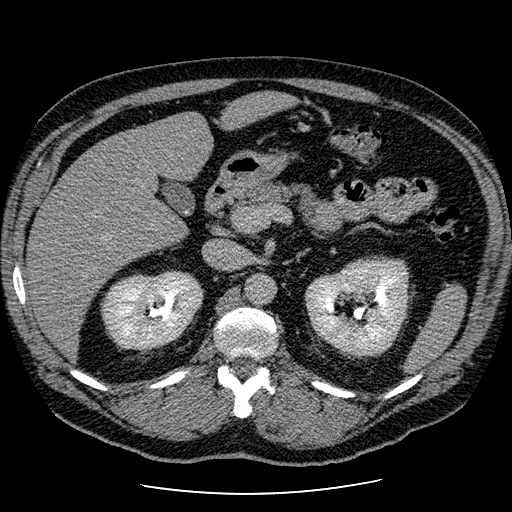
Picture 1: Axial slice of a delayed-phase CT, soft-tissue window (W 360, L 60).
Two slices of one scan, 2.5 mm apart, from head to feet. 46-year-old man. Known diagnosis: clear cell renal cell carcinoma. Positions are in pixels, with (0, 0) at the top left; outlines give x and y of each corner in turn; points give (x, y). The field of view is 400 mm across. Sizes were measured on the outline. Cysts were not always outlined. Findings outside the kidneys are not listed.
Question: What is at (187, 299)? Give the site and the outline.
Answer: Right kidney, 8.3 × 6.2 cm; <outline>172 270 187 273 198 280 203 290 202 303 192 321 177 339 160 347 136 349 118 347 109 337 102 318 101 302 110 286 119 279 136 274 156 276</outline>.
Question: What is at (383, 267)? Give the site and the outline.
Answer: Left kidney, 8.9 cm in long axis; <outline>387 257 400 259 405 262 408 273 407 308 396 339 391 347 375 356 357 357 340 352 317 336 310 323 304 299 306 289 311 282 320 276 337 272 349 262 358 259</outline>.
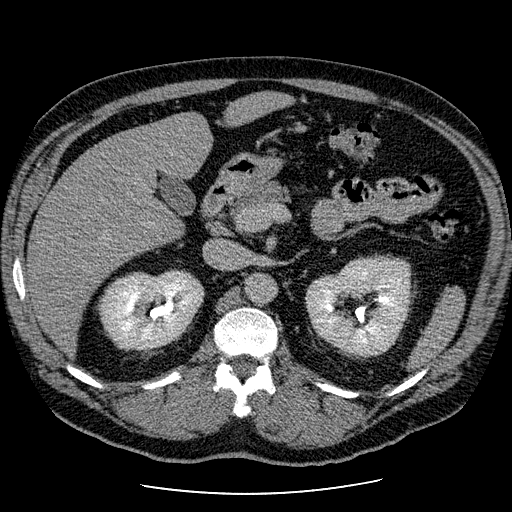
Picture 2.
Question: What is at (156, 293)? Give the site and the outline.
Answer: Right kidney, 8.6 cm in long axis; <outline>174 269 188 272 199 279 204 289 203 301 191 323 177 340 152 349 126 350 116 347 106 334 97 306 104 289 114 278 138 271 156 276</outline>.
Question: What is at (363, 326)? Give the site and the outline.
Answer: Left kidney, 9.1 × 7.6 cm; <outline>377 254 405 259 411 268 410 304 407 317 392 347 375 356 353 356 342 353 317 335 304 299 307 288 314 279 338 273 350 260</outline>.